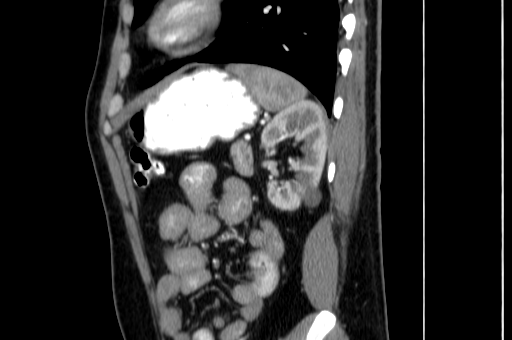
TECHNIQUE: Sagittal reformat of a contrast-enhanced CT (arterial phase), soft-tissue window.
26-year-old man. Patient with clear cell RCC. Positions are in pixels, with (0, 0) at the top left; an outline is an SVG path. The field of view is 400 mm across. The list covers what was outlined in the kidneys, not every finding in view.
FINDINGS:
1. Left kidney: 9.0 × 5.2 cm; outline M301 100H311L322 107L326 149L322 174L317 187L309 180L300 179V205L294 210H280L267 196L269 162H277V179H294L296 173L289 169L288 158L303 156L300 148L303 142L294 145L293 138L287 137L277 143L274 154L267 155L261 147V133L279 111Z.
2. A cyst in the lower pole of the left kidney is seen (2.4 × 1.6 cm); outline M301 179L309 180L318 189L320 197L317 205L307 206L301 200Z.